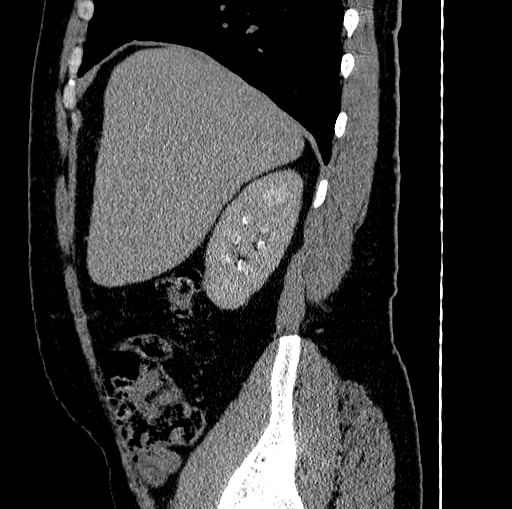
Sagittal reformat of a delayed-phase CT, soft-tissue window (W 300, L 70).
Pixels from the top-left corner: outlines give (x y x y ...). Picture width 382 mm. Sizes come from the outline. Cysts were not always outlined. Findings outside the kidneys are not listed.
The right kidney is seen (118 × 55 mm, mean 90 HU); outline (294 170 302 179 303 190 290 242 263 284 245 304 233 309 221 309 209 298 202 283 206 268 205 254 216 224 225 208 249 183 273 172).